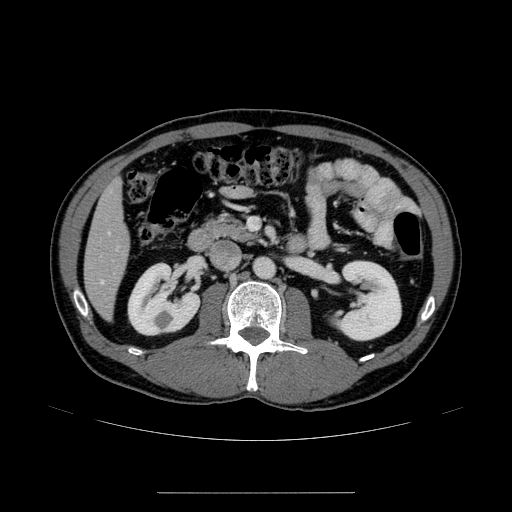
TECHNIQUE: Contrast-enhanced CT, axial slice, soft-tissue window (W 400, L 90).
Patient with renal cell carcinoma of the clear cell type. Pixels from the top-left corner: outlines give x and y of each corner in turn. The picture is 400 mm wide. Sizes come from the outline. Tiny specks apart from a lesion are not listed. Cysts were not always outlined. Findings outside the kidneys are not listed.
FINDINGS:
1. The right kidney is seen (59 × 54 mm); <outline>161 262 180 274 178 285 185 283 187 287 184 291 190 287 199 296 200 302 195 315 181 329 146 335 136 331 130 323 128 301 138 277 148 267</outline>.
2. Left kidney: 65 mm in long axis; <outline>354 260 372 261 387 269 396 282 401 302 401 315 396 327 365 341 349 338 329 321 336 311 348 311 350 301 354 299 354 295 348 290 350 288 358 289 358 285 346 280 338 282 343 266</outline>.